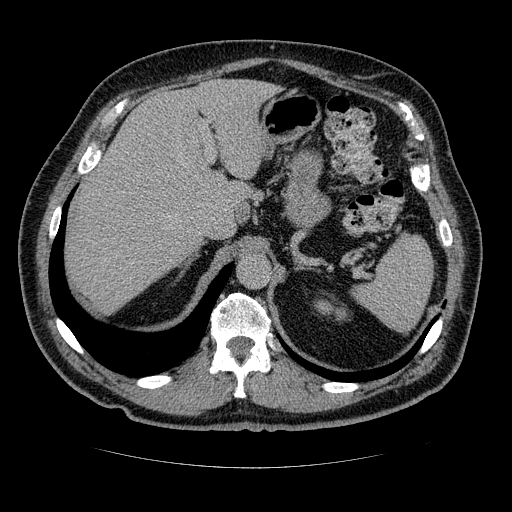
Picture 1: Axial slice of a delayed-phase CT, soft-tissue window.
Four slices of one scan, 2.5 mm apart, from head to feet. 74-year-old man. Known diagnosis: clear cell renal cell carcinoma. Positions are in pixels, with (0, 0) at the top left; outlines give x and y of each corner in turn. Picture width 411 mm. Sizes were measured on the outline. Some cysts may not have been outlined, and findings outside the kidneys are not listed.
- Left kidney: <outline>319 299 323 299 331 302 335 306 341 306 345 308 348 315 347 319 345 320 337 320 335 319 335 315 333 313 321 314 315 308 314 306 314 301</outline>
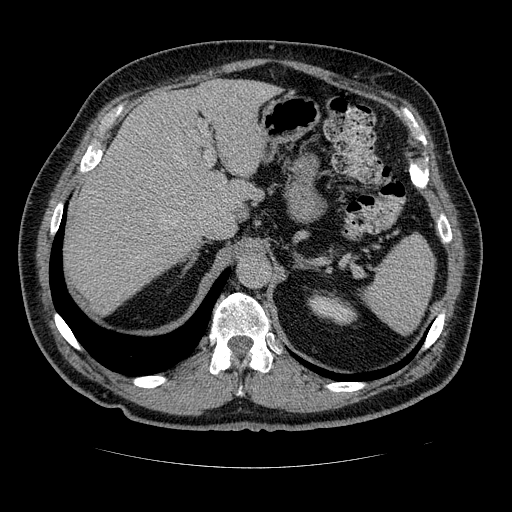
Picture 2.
- Left kidney: 44 mm in long axis; <outline>314 292 320 292 323 295 332 294 348 302 357 313 357 319 345 325 337 324 313 313 306 304 306 300</outline>
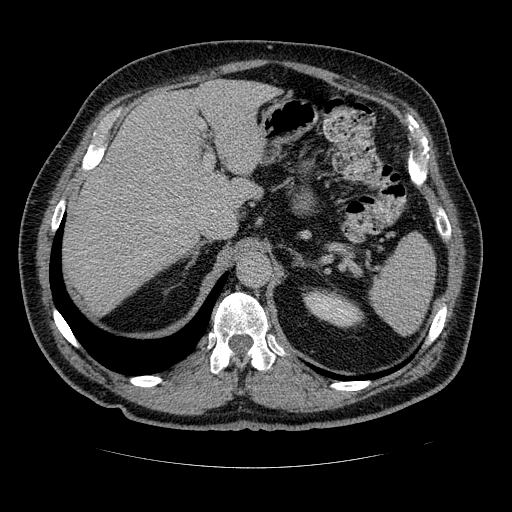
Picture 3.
- Left kidney: 54 mm in long axis; <outline>313 289 336 292 359 306 363 319 360 323 345 328 320 320 307 309 302 293</outline>
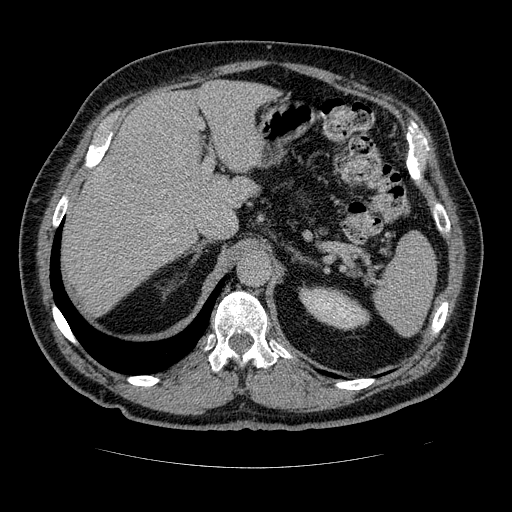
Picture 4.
- Left kidney: 62 × 29 mm; <outline>303 287 323 287 343 292 368 311 369 320 364 325 347 330 329 325 306 311 299 298 299 290</outline>